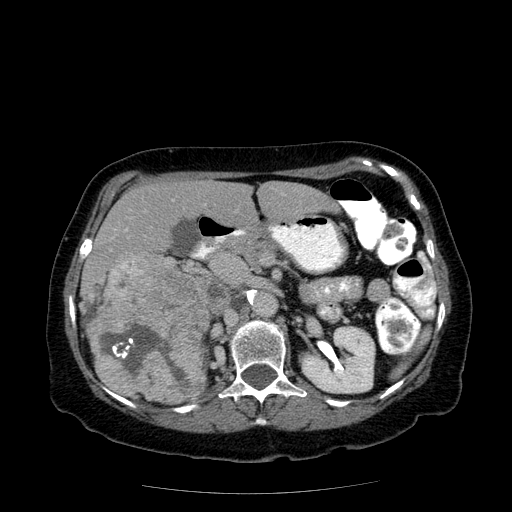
Picture 1: Axial slice of a delayed-phase CT, soft-tissue window (W 400, L 90).
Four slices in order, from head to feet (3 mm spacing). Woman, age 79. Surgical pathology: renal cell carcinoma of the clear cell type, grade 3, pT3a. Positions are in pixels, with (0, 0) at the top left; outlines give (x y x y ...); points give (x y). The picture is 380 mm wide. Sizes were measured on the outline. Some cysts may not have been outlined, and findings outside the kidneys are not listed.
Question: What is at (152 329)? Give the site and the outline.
Answer: Right renal mass, 120 × 114 mm, averaging 110 HU; outline (143 253 171 257 180 265 205 269 227 287 228 304 212 318 204 335 208 351 204 363 207 384 195 400 165 404 148 400 138 392 122 394 105 385 97 375 85 325 102 301 110 269 120 258).
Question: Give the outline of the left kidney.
Answer: Outline (346 326 363 329 369 334 375 349 373 384 370 389 357 393 332 393 316 387 305 376 300 364 300 356 302 353 317 351 318 345 325 342 331 344 336 355 339 357 341 352 333 343 335 329), 58 mm in long axis, about 205 HU.
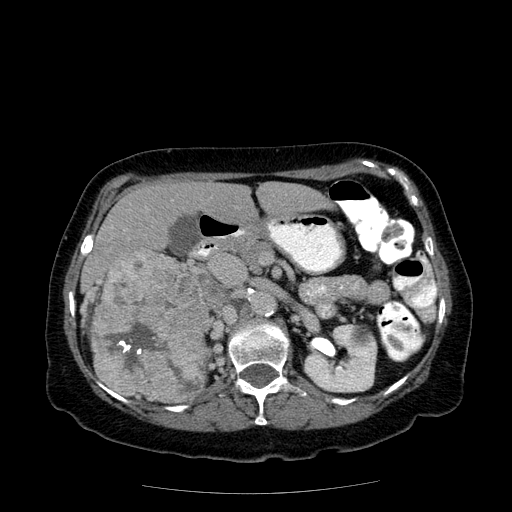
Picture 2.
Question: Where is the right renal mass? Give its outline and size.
Answer: Outline (142 250 167 255 196 271 205 272 224 290 224 303 218 309 210 311 211 322 204 336 205 343 210 350 205 363 205 385 192 401 165 403 148 400 137 392 125 395 107 385 96 375 88 336 94 307 100 301 107 273 113 262 123 255), 120 × 109 mm, mean 120 HU.
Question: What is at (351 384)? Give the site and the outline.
Answer: Left kidney, 58 × 52 mm, about 205 HU; outline (348 324 355 325 351 336 355 343 364 346 372 335 376 343 372 385 363 391 335 392 323 389 305 374 303 367 304 359 324 341 332 342 332 333 334 327).
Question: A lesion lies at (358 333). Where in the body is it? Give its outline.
Answer: Outer part of the left renal cyst, 17 × 15 mm; outline (357 324 363 324 368 326 371 331 369 340 364 345 356 343 352 337 354 328).
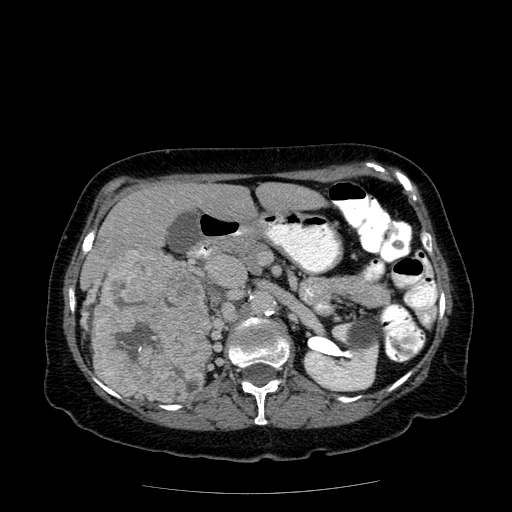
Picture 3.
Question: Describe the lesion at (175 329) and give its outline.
Answer: Right renal mass, 121 mm in long axis, mean 115 HU; outline (129 250 161 251 183 261 204 279 208 288 219 295 217 301 209 298 206 300 210 327 206 337 211 354 204 366 202 388 191 400 162 402 149 400 140 394 126 396 107 384 94 371 90 335 93 309 99 301 108 269 117 257).
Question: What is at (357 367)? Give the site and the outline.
Answer: Left kidney (part 1 of 2), 58 × 41 mm, averaging 230 HU; outline (325 340 337 344 343 351 347 349 353 352 378 345 373 382 364 389 354 391 331 390 320 385 305 370 303 361 305 355).
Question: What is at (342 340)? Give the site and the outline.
Answer: Left kidney (part 2 of 2); outline (351 323 351 324 346 331 346 343 344 346 333 339 331 332 333 327 336 325).
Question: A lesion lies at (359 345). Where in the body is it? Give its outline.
Answer: Left renal cyst, 29 × 23 mm, about 20 HU; outline (359 319 373 320 378 325 380 331 380 337 378 343 367 349 359 351 352 351 347 349 346 346 347 331 352 322).
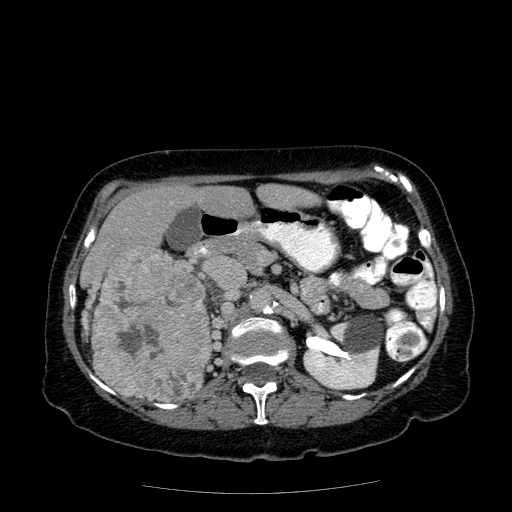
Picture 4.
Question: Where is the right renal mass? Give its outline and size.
Answer: Outline (154 248 187 262 206 289 204 303 209 320 211 354 204 366 201 388 193 398 183 402 122 395 101 379 92 366 94 309 109 266 115 257 127 250), 121 mm in long axis, mean 120 HU.
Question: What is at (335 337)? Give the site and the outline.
Answer: Left kidney (part 1 of 2), 17 × 10 mm; outline (346 322 347 323 343 332 343 340 341 344 331 337 330 330 331 326 336 324).
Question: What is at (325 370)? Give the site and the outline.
Answer: Left kidney (part 2 of 2), 58 × 38 mm, mean 245 HU; outline (323 340 337 344 352 355 379 348 374 380 365 387 336 389 320 384 306 370 304 354).
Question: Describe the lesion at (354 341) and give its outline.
Answer: Left renal cyst, 35 × 28 mm, averaging 20 HU; outline (372 314 379 319 383 330 383 337 379 346 363 353 350 354 343 346 344 333 348 322 357 316).